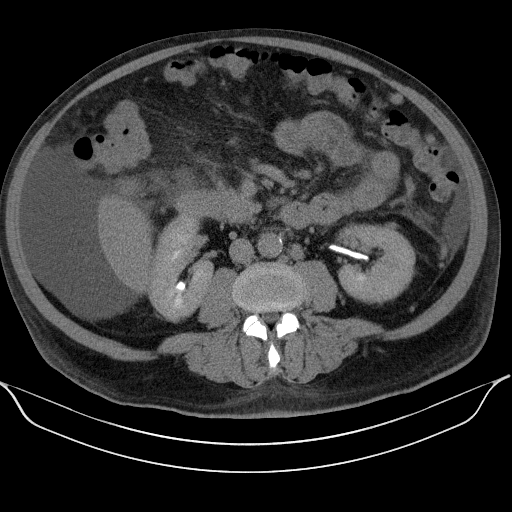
Picture 1: Axial slice of a contrast-enhanced CT (delayed phase), soft-tissue window (W 360, L 60).
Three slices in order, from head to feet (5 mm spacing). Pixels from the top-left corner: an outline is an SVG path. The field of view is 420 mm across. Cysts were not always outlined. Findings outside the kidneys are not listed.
FINDINGS:
1. Right kidney: 90 mm in long axis, averaging 75 HU; outline M178 214H184L199 219L201 224L199 232L205 238L204 245L195 260L202 253L208 252L213 264V272L207 293L197 309L175 323L166 320L155 312L147 293L157 235L171 219Z.
2. The picture shows the left kidney, 74 mm in long axis, averaging 70 HU; outline M347 223L384 225L397 230L410 242L415 254L414 273L408 287L393 299L382 303H365L348 295L340 284L337 272L341 265L338 258L341 250L335 239L338 230Z.
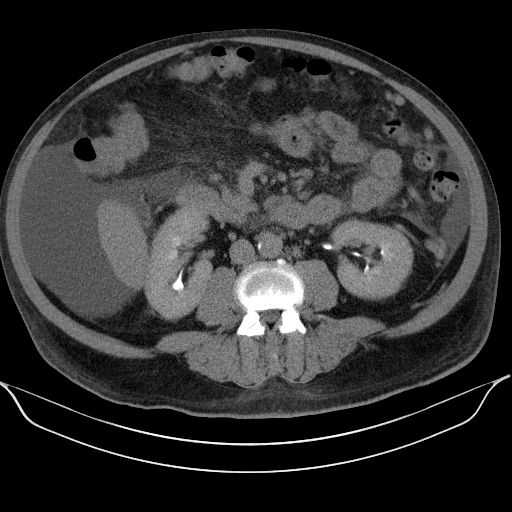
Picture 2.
FINDINGS:
1. The picture shows the right kidney, 95 mm in long axis, mean 75 HU; outline M178 208H192L207 215L209 225L204 233L206 239L194 249L208 251L212 270L197 307L175 321L167 320L150 308L144 294L151 241L169 214Z.
2. The picture shows the left kidney, 76 × 66 mm, mean 65 HU; outline M352 218L363 219L398 230L409 240L413 253L411 271L398 292L381 300H371L347 292L338 280L337 255L329 239L337 223Z.
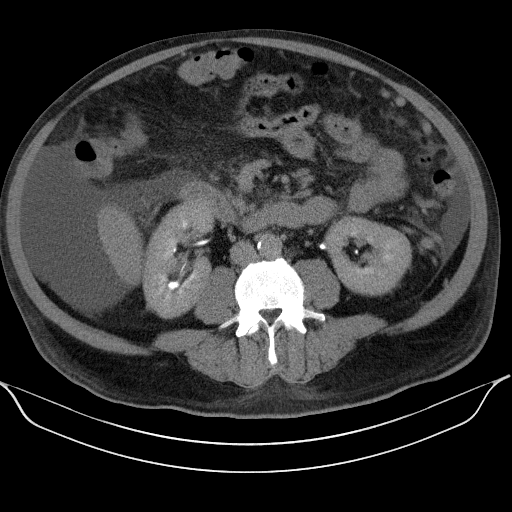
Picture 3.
FINDINGS:
1. The right kidney is seen (100 × 57 mm, about 70 HU); outline M184 202L204 204L211 208L215 219L212 232L205 237L208 240L207 256L211 271L193 308L184 314L166 319L149 310L145 304L142 278L146 245L170 208Z.
2. The left kidney is seen (76 × 65 mm, about 65 HU); outline M348 215L359 216L399 230L405 235L410 243V267L391 292L371 296L354 293L339 281L324 241L326 231L333 221Z.